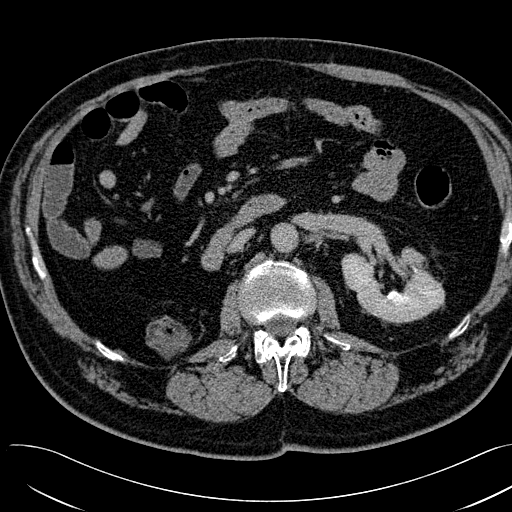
Picture 1: Axial slice of a delayed-phase CT, soft-tissue window (W 350, L 50).
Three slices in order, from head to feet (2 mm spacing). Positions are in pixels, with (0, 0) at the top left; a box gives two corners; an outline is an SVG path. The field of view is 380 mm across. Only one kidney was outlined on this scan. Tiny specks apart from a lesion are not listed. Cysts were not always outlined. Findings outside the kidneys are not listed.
FINDINGS:
1. The picture shows the left kidney (part 1 of 2), 8 × 4 mm; box x1=378 y1=269 x2=383 y2=279.
2. The picture shows the left kidney (part 2 of 2), 83 × 58 mm; outline M377 245L387 246L395 256L400 255L403 249L411 248L425 259L416 267L425 269L442 284L445 292L444 303L418 319L399 323L385 321L363 310L356 292L345 282L342 260L351 253L362 254V248L368 247L375 256V246Z.
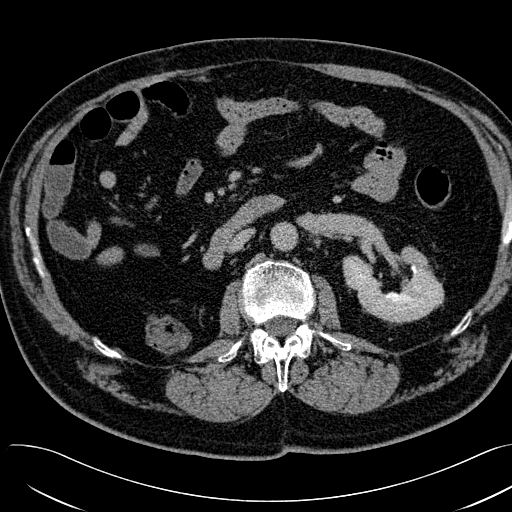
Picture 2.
FINDINGS: Left kidney: 81 mm in long axis; outline M377 247H387L398 255L404 247H412L426 257L442 283L443 302L417 319L400 323L384 320L364 311L357 291L346 284L343 268L346 257L357 256L368 262L363 249L370 248L375 258L371 265L372 275L377 278L379 273L382 274L380 279L382 291L399 292L402 276L411 277L410 266L399 265L400 273L392 275L390 266Z.
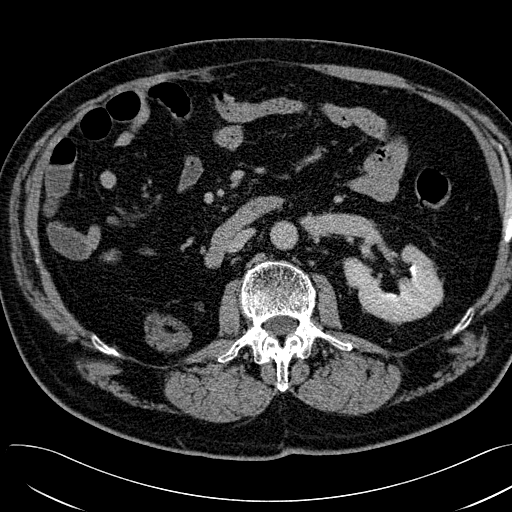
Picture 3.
FINDINGS:
1. The picture shows the left kidney (part 1 of 4), 10 mm in long axis; box x1=363 y1=250 x2=374 y2=260.
2. Left kidney (part 2 of 4): outline M387 248L397 254V258L395 259L394 264L385 259L380 249Z.
3. The picture shows the left kidney (part 3 of 4), 5 mm in long axis; box x1=390 y1=268 x2=395 y2=273.
4. The picture shows the left kidney (part 4 of 4), outline M405 246H413L432 261L442 282L443 299L439 305L419 318L399 323L385 320L364 310L357 289L347 282L345 259L355 257L370 265L373 276L382 274V290L397 293L398 279L411 275L408 265L400 260V255Z.